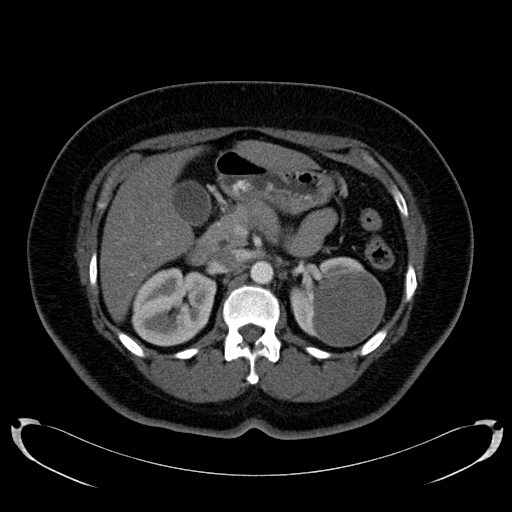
Picture 1: Contrast-enhanced CT, axial slice, soft-tissue window (W 450, L 110).
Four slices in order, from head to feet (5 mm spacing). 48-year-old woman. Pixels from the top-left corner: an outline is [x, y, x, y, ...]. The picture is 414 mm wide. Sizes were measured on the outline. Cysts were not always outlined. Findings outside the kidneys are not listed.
The picture shows the right kidney, 76 × 60 mm; outline [171, 268, 179, 269, 184, 275, 195, 271, 210, 277, 216, 285, 207, 323, 192, 339, 161, 346, 137, 335, 132, 322, 133, 304, 139, 288, 148, 277]. The left kidney is seen; outline [335, 257, 351, 258, 361, 263, 365, 270, 335, 272, 320, 281, 313, 291, 313, 330, 318, 338, 301, 330, 294, 317, 289, 299, 290, 289, 299, 285, 302, 277, 323, 261]. The picture shows a left renal mass, 68 × 58 mm; outline [366, 271, 376, 277, 385, 299, 384, 310, 377, 327, 365, 339, 346, 346, 330, 345, 319, 339, 313, 325, 315, 288, 331, 274].
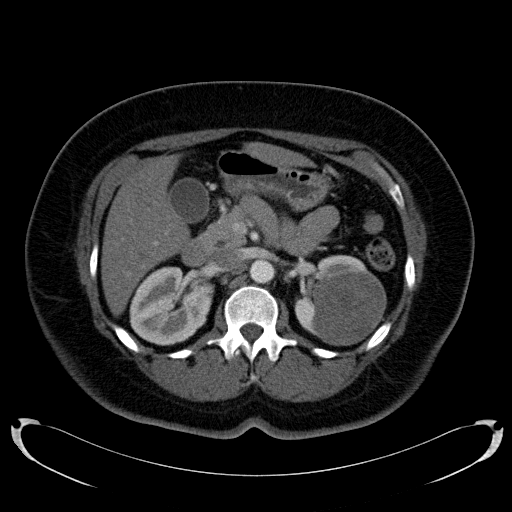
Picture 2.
The right kidney is seen (74 × 62 mm); outline [174, 266, 180, 268, 184, 275, 193, 272, 212, 283, 211, 305, 205, 323, 191, 336, 183, 341, 161, 345, 143, 339, 135, 333, 130, 323, 129, 311, 135, 291, 146, 276, 162, 267]. The left kidney is seen; outline [332, 255, 349, 255, 360, 260, 368, 271, 336, 271, 327, 274, 316, 283, 312, 325, 317, 336, 301, 326, 294, 304, 300, 294, 301, 284, 314, 265]. Left renal mass: 68 mm in long axis; outline [336, 272, 369, 272, 377, 278, 386, 297, 382, 318, 364, 339, 349, 345, 330, 344, 318, 337, 313, 325, 316, 283, 327, 274].
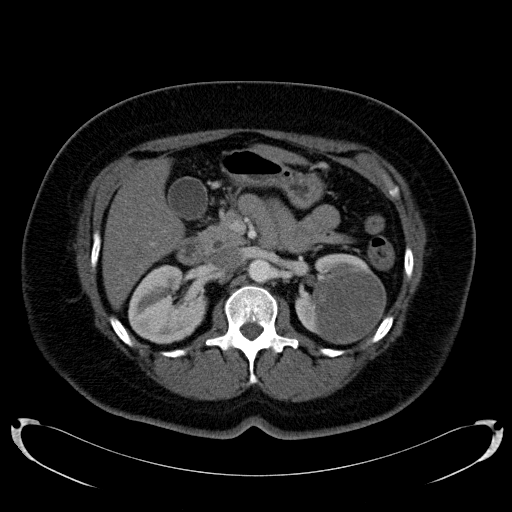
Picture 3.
The picture shows the right kidney, 66 mm in long axis; outline [169, 264, 178, 267, 203, 288, 207, 304, 202, 320, 189, 335, 169, 343, 158, 343, 135, 333, 129, 322, 128, 309, 135, 288, 153, 269]. The picture shows the left kidney, outline [332, 253, 346, 253, 360, 258, 372, 273, 363, 269, 341, 269, 324, 276, 313, 287, 304, 284, 306, 290, 313, 291, 314, 324, 318, 333, 302, 326, 295, 310, 295, 300, 303, 277, 308, 272, 314, 275, 316, 273, 314, 268, 315, 260]. A left renal mass is seen (68 × 59 mm); outline [340, 270, 362, 270, 377, 276, 384, 288, 386, 299, 383, 313, 371, 332, 363, 338, 347, 343, 335, 343, 321, 338, 315, 324, 313, 294, 315, 284, 324, 276].
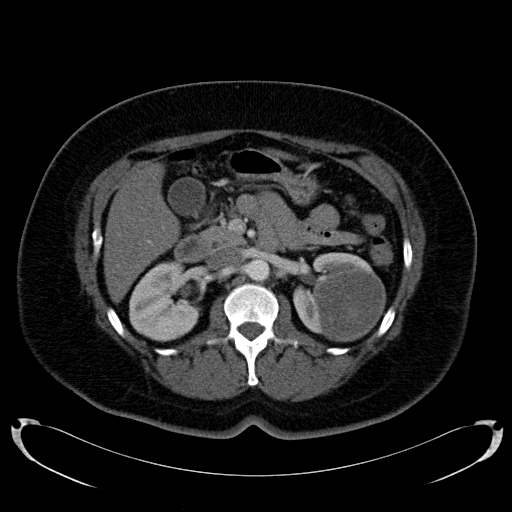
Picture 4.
Right kidney: 66 × 58 mm; outline [175, 262, 183, 265, 190, 277, 188, 283, 194, 288, 187, 298, 198, 300, 198, 320, 179, 338, 165, 341, 150, 339, 132, 326, 129, 318, 129, 301, 135, 285, 149, 269, 159, 263]. The left kidney is seen; outline [344, 252, 356, 255, 369, 263, 374, 273, 362, 268, 347, 268, 332, 272, 319, 281, 313, 288, 313, 299, 322, 334, 313, 332, 302, 324, 293, 301, 294, 289, 299, 285, 313, 289, 312, 286, 301, 282, 301, 276, 318, 255]. A left renal mass is seen (65 mm in long axis); outline [346, 269, 362, 269, 377, 276, 385, 291, 385, 302, 375, 326, 357, 339, 339, 341, 328, 339, 320, 326, 314, 299, 314, 287, 330, 274].
The left renal mass proved to be papillary renal cell carcinoma.